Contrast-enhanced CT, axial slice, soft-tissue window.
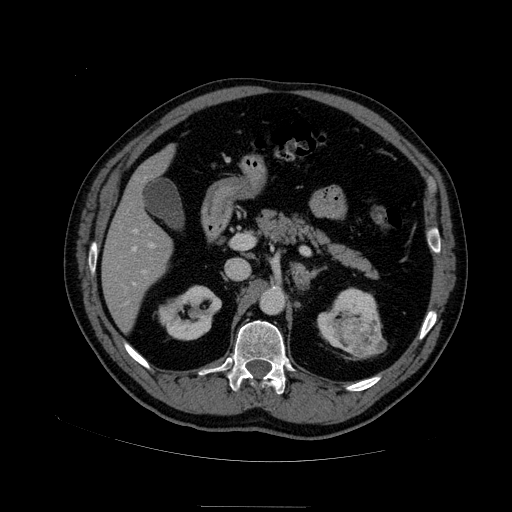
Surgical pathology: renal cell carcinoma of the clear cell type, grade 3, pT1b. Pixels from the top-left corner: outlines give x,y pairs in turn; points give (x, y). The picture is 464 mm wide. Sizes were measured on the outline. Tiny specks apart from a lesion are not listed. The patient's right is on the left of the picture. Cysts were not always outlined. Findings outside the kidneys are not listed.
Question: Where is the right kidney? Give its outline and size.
Answer: Outline (191,286,207,287,221,302,208,332,188,340,172,337,159,321,157,311,159,305), 6.0 cm in long axis.
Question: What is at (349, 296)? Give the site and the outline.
Answer: Left kidney; outline (352,287,371,293,376,301,380,320,372,314,350,315,340,320,338,341,347,349,347,352,332,346,321,337,316,321,320,312,329,309,339,291).
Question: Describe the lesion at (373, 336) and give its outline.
Answer: Left renal mass, 4.9 cm in long axis; outline (372,315,380,321,381,335,386,340,386,349,375,356,358,359,348,352,339,341,339,324,340,320,350,316).